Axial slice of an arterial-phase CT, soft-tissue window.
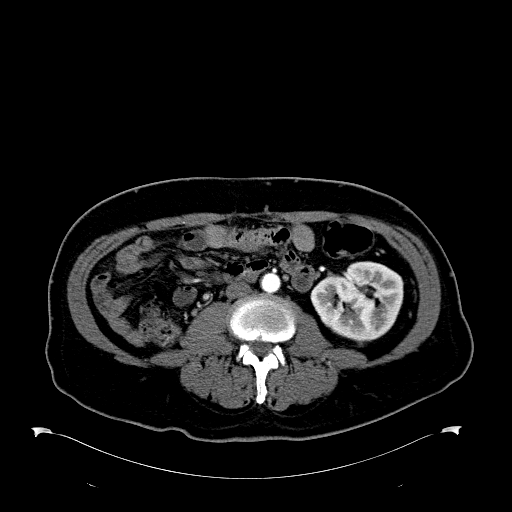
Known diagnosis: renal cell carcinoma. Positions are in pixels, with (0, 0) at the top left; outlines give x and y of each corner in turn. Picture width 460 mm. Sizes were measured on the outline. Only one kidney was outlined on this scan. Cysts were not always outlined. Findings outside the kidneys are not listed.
- Left kidney: 84 mm in long axis; <outline>359 261 371 261 386 266 401 276 402 281 402 299 395 320 385 333 368 341 357 341 331 330 321 320 311 301 311 291 319 281 327 276 341 276 347 266</outline>